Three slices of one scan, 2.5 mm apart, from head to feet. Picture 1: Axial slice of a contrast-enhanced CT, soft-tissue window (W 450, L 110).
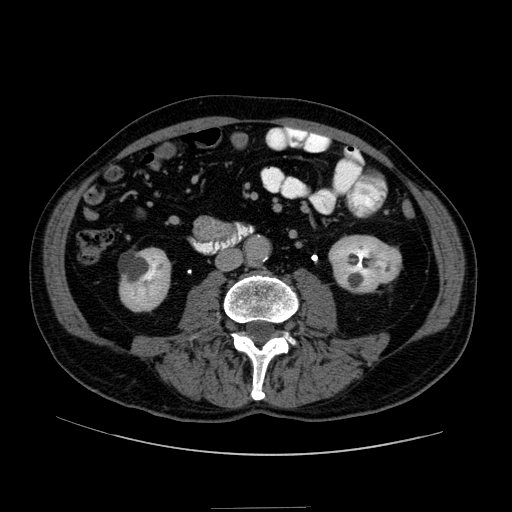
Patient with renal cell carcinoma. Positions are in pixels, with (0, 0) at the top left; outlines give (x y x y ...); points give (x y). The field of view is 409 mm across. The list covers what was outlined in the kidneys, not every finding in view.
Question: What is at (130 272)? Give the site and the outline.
Answer: Right renal cyst, 2.7 cm in long axis, about 15 HU; outline (131 250 144 257 148 265 145 273 139 281 133 283 127 282 125 275 119 273 118 267 120 254).
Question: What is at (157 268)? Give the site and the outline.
Answer: Right kidney, 5.6 cm in long axis, mean 170 HU; outline (148 247 159 248 171 264 167 295 150 312 132 312 119 299 120 274 125 275 130 284 139 281 149 265 144 257 135 252).
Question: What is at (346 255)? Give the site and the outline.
Answer: Left kidney, 6.1 × 4.8 cm; outline (345 236 373 236 398 248 402 258 402 268 395 280 388 284 378 285 375 292 352 293 336 284 328 256 331 246).
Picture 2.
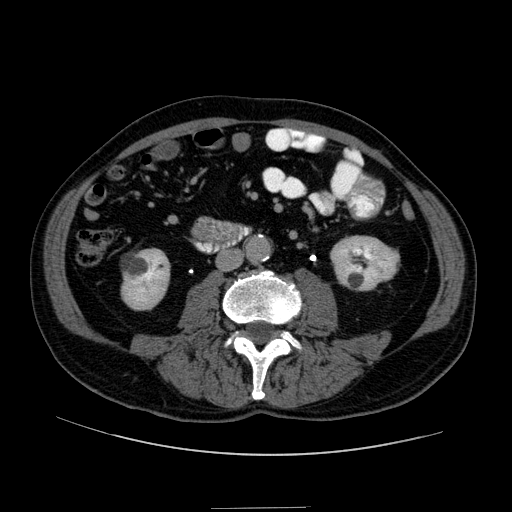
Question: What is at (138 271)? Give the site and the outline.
Answer: Right renal cyst, 2.4 × 1.7 cm, about 15 HU; outline (133 252 136 256 143 258 147 266 145 272 139 275 132 275 122 270 120 264 121 256).
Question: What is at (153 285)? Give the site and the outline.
Answer: Right kidney, 5.4 × 3.9 cm, mean 170 HU; outline (149 248 160 249 170 264 167 289 162 300 150 310 135 311 121 299 122 271 132 276 145 272 147 262 135 252).
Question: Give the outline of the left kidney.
Answer: Outline (356 235 379 239 397 250 400 266 390 280 371 290 350 289 338 283 331 263 331 249 341 239), 5.7 × 4.5 cm, about 160 HU.
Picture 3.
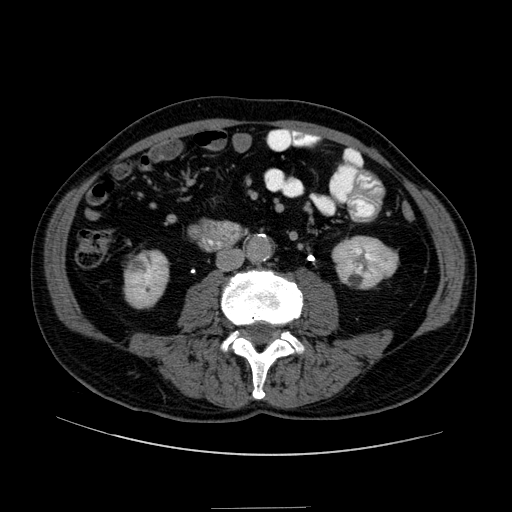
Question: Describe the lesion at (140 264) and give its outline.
Answer: Outer part of the right renal cyst, 1.9 × 1.3 cm; outline (128 254 133 254 136 259 142 261 145 270 132 269 130 265 124 268 123 265 128 260).
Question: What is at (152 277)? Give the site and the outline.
Answer: Right kidney, 5.1 cm in long axis, mean 160 HU; outline (144 250 159 250 169 262 168 282 160 299 154 306 143 309 133 308 124 299 122 289 124 269 130 265 132 270 144 271 146 268 143 263 135 258 135 254).
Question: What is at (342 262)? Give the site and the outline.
Answer: Left kidney, 5.6 × 4.3 cm, mean 165 HU; outline (367 236 380 240 397 251 399 262 389 278 368 289 356 288 360 286 363 277 354 272 346 278 348 285 342 283 334 267 331 252 343 239).